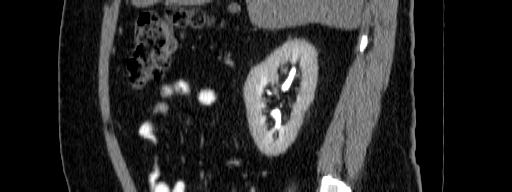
Contrast-enhanced CT, sagittal reformat, soft-tissue window (W 360, L 60).
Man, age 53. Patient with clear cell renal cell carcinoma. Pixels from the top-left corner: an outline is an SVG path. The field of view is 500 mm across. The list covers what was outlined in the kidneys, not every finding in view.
- Right kidney: 121 × 70 mm; outline M303 38L312 44L317 52L318 70L314 96L299 132L285 152L278 155H265L260 152L249 130L244 100V82L251 67L263 60L286 39Z